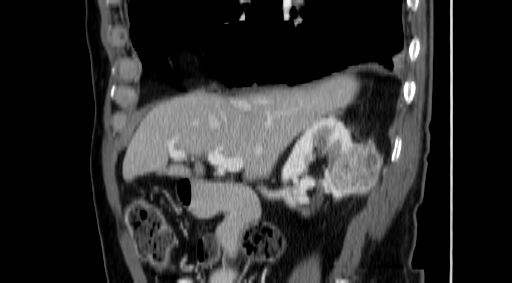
TECHNIQUE: Contrast-enhanced CT, sagittal reformat, soft-tissue window (W 450, L 110).
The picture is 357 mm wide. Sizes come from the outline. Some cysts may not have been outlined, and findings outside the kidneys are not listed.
FINDINGS:
1. The picture shows the right kidney.
2. A tumor in the middle part of the right kidney is seen (4.3 × 3.4 cm, about 135 HU).
IMPRESSION: Tissue diagnosis of the tumor in the middle part of the right kidney: clear cell RCC.